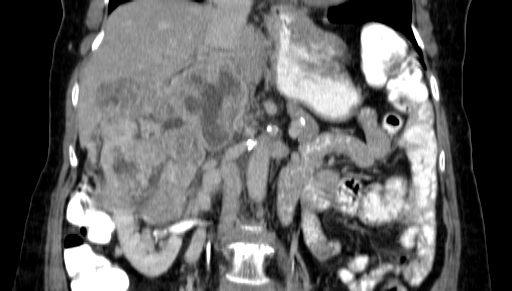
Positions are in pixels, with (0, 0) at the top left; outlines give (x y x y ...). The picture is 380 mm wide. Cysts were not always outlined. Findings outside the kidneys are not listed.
FINDINGS:
1. The right kidney is seen (58 × 46 mm); outline (113 214 134 216 149 224 177 223 182 233 182 244 166 272 159 276 147 276 130 265 119 244).
2. A right renal mass is seen (145 × 96 mm, about 100 HU); outline (206 53 213 53 231 63 242 75 247 85 248 96 244 110 237 121 229 143 220 149 207 152 190 186 192 191 181 218 167 223 148 223 134 215 112 213 97 205 93 193 96 184 102 179 99 163 103 141 98 131 102 115 99 102 105 93 110 92 114 87 125 84 129 81 143 81 151 85 167 83 190 66 197 57).
IMPRESSION: Pathology of the right renal mass: clear cell RCC.
Coronal reformat of a delayed-phase CT, soft-tissue window (W 400, L 90).